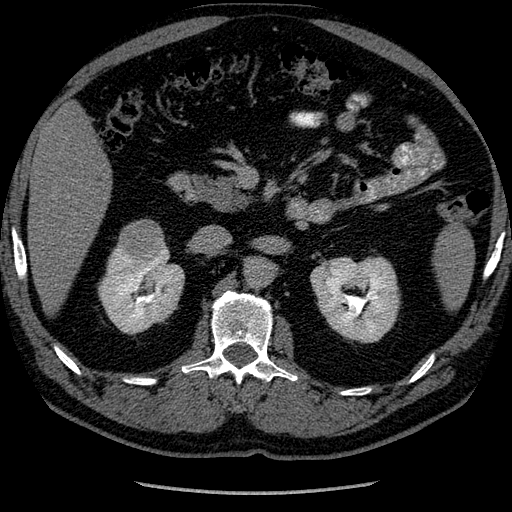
Picture 1: Contrast-enhanced CT (delayed phase), axial slice, soft-tissue window.
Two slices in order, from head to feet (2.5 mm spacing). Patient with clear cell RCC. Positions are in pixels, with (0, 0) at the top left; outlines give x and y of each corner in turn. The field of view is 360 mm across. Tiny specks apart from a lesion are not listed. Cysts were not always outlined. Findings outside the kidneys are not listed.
- Right kidney: 6.8 × 5.7 cm; <outline>116 244 120 253 139 270 163 260 167 247 170 255 168 261 178 264 185 274 178 306 163 322 132 335 117 329 98 296 97 285 105 272 108 257</outline>
- Mass in the right kidney: 3.7 × 3.5 cm; <outline>149 219 157 222 162 230 166 255 163 260 154 265 138 269 131 265 120 253 117 246 117 239 120 230 123 226 134 221</outline>
- Left kidney: 7.0 × 6.3 cm; <outline>381 256 389 261 396 274 400 293 397 318 393 326 377 341 364 343 344 338 332 330 321 314 311 287 310 273 322 262 334 258 348 257 357 262 367 257</outline>
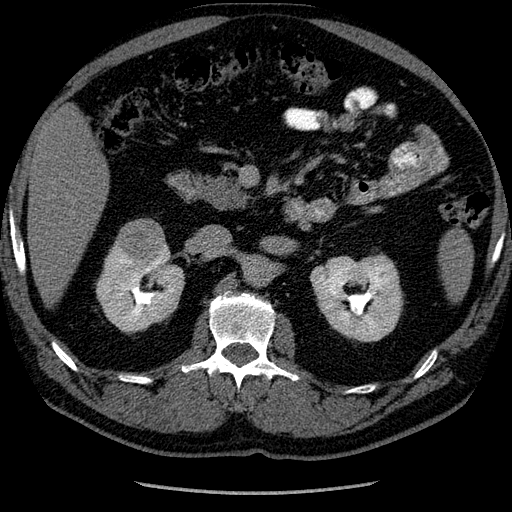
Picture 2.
- Right kidney: 6.9 × 6.2 cm; <outline>114 241 120 254 133 270 138 272 154 268 165 259 169 247 173 262 185 275 185 285 178 305 169 318 152 323 143 331 129 334 119 331 104 316 96 298 95 283 103 259</outline>
- Mass in the right kidney: 3.9 cm in long axis; <outline>147 218 157 222 162 228 167 255 154 267 138 271 133 270 120 254 115 239 120 227 128 221</outline>
- Left kidney: 7.2 × 6.4 cm; <outline>382 253 395 262 399 274 399 283 403 293 403 305 399 320 394 331 379 340 359 341 348 338 333 329 321 314 309 275 312 269 332 257 348 256 357 261 369 255</outline>